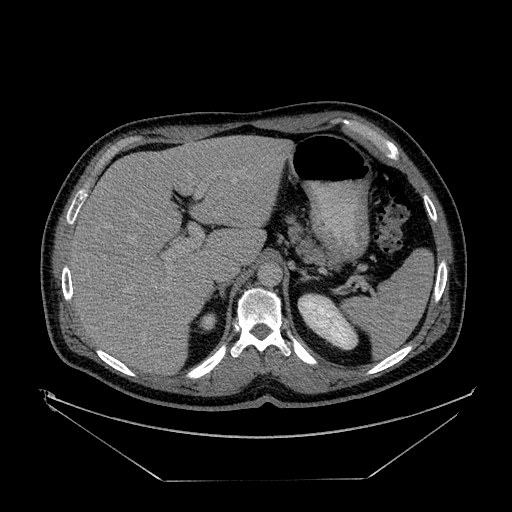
Picture 1: Axial slice of a contrast-enhanced CT, soft-tissue window (W 400, L 90).
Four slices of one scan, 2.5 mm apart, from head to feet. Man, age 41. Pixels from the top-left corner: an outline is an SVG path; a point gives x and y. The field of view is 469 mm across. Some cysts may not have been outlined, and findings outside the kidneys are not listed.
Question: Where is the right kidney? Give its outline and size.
Answer: Outline M211 312L215 314L216 321L214 327L209 331H202L198 323L202 316Z, 20 × 15 mm, about 95 HU.
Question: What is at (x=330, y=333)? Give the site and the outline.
Answer: Left kidney, about 165 HU; outline M306 293L327 296L354 327L358 336L357 345L350 350H343L314 333L301 316L297 306L298 298Z.
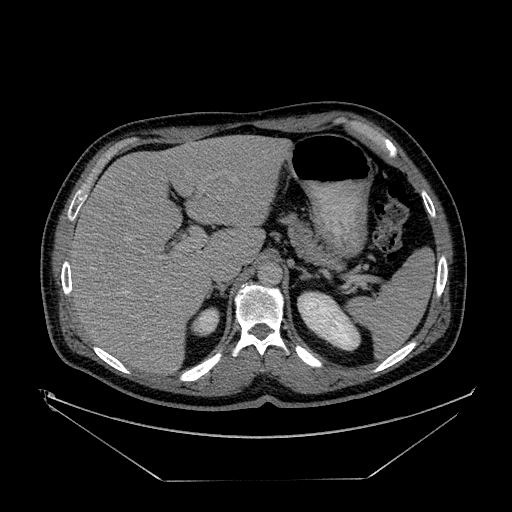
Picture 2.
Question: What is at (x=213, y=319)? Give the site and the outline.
Answer: Right kidney, 32 × 22 mm, mean 130 HU; outline M209 307H214L219 311V321L214 332L204 336H198L193 334L191 328L193 319L202 310Z.
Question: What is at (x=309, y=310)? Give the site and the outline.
Answer: Left kidney, 72 mm in long axis, mean 165 HU; outline M303 292H321L331 296L357 328L359 345L354 350H342L316 336L301 318L296 303L298 296Z.
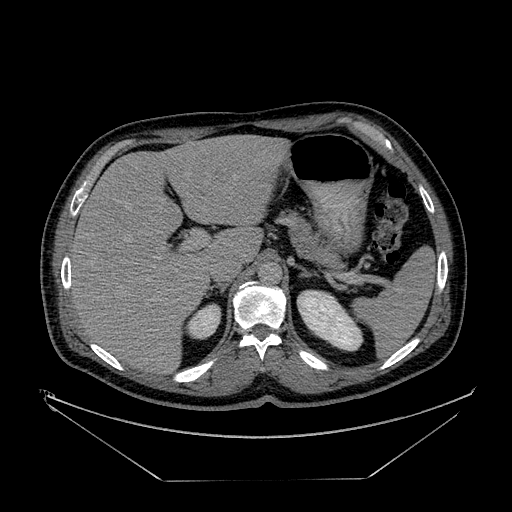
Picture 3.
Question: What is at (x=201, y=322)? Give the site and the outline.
Answer: Right kidney, 41 mm in long axis, averaging 145 HU; outline M211 302H214L219 305L221 309V315L219 324L213 334L205 339L200 340L193 339L188 336L186 332V325L192 314L203 306Z.
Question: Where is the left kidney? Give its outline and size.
Answer: Outline M312 289L332 293L362 332L363 341L359 349L342 350L314 336L297 309L296 298L300 292Z, 75 × 38 mm, averaging 170 HU.
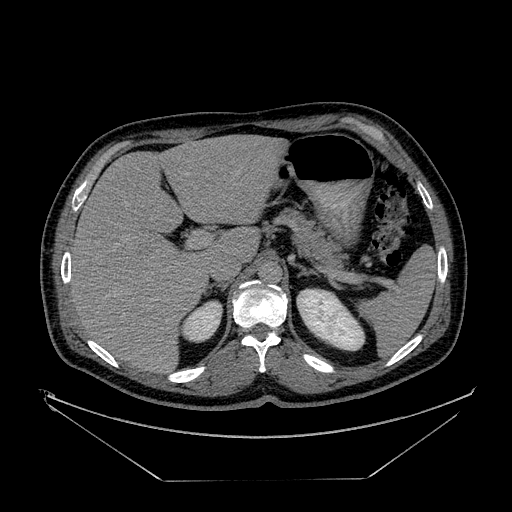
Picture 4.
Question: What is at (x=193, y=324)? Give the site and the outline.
Answer: Right kidney, 47 × 30 mm, mean 150 HU; outline M215 300L219 301L222 305L223 311L219 326L214 335L206 341L200 342L189 341L184 339L181 329L183 319L192 310L206 301Z.
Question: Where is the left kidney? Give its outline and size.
Answer: Outline M305 288H319L333 292L363 328V345L358 350H343L314 336L297 309L298 292Z, 77 mm in long axis, about 170 HU.